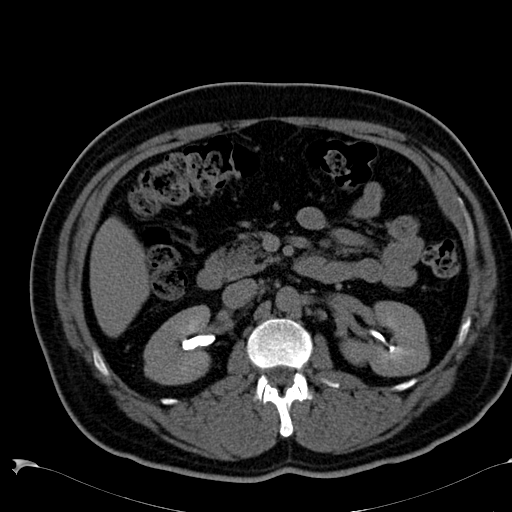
Picture 1: Axial slice of a delayed-phase CT, soft-tissue window (W 450, L 110).
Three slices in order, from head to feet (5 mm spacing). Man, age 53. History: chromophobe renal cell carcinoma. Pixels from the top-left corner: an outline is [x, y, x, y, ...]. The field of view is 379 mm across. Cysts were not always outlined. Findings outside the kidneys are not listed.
[{"finding": "right kidney", "details": "69 × 49 mm, mean 135 HU", "outline": "[198, 305, 208, 306, 209, 323, 216, 324, 217, 332, 214, 342, 206, 350, 211, 361, 208, 371, 195, 380, 173, 385, 161, 384, 146, 377, 143, 354, 153, 332, 170, 317, 184, 309]"}, {"finding": "left kidney", "details": "68 × 56 mm, averaging 85 HU", "outline": "[376, 302, 399, 302, 411, 307, 423, 320, 430, 357, 426, 367, 413, 374, 383, 376, 375, 373, 368, 363, 357, 365, 344, 358, 339, 346, 341, 337, 347, 333, 350, 337, 357, 336, 352, 327, 357, 323, 366, 326, 362, 316]"}]
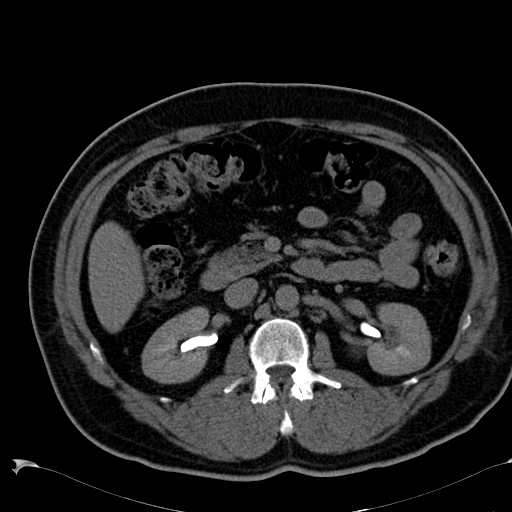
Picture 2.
[{"finding": "right kidney", "details": "68 mm in long axis", "outline": "[197, 306, 207, 307, 209, 319, 215, 328, 215, 341, 209, 351, 208, 359, 201, 373, 187, 381, 169, 384, 160, 383, 144, 375, 142, 368, 142, 353, 157, 328, 189, 308]"}, {"finding": "left kidney", "details": "60 × 54 mm, averaging 100 HU", "outline": "[382, 303, 409, 305, 424, 316, 431, 337, 431, 355, 424, 368, 399, 375, 382, 374, 371, 368, 362, 350, 358, 353, 354, 351, 353, 339, 365, 336, 360, 330, 361, 322, 369, 312, 372, 317, 376, 317, 376, 308]"}]
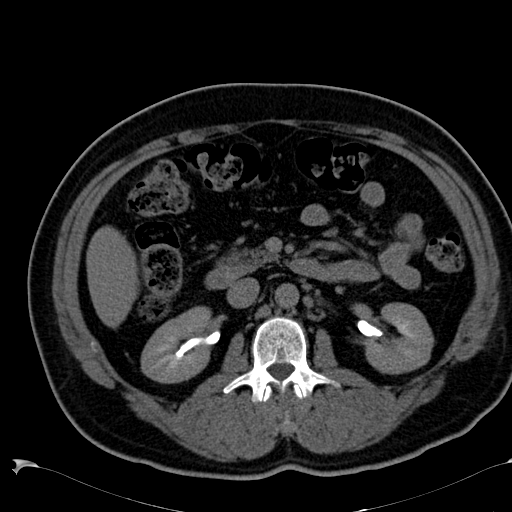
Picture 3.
[{"finding": "right kidney", "details": "69 × 46 mm", "outline": "[192, 307, 209, 307, 214, 322, 214, 342, 206, 367, 194, 376, 174, 383, 162, 383, 147, 377, 141, 369, 141, 356, 155, 329]"}, {"finding": "left kidney", "details": "56 × 55 mm, about 110 HU", "outline": "[393, 302, 409, 304, 424, 314, 434, 341, 427, 363, 407, 372, 390, 374, 380, 372, 368, 363, 359, 338, 360, 329, 372, 314, 379, 315, 383, 305]"}]